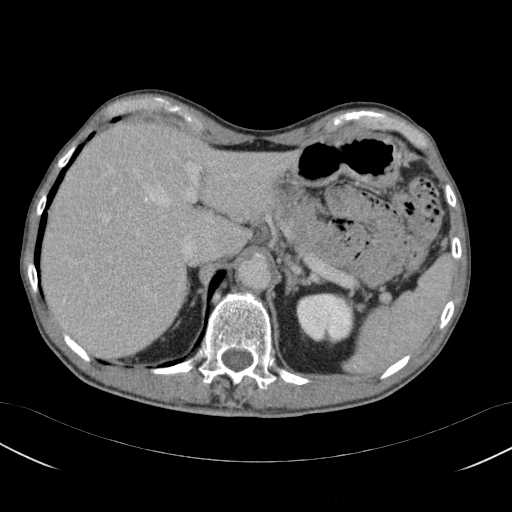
Picture 1: Contrast-enhanced CT, axial slice, soft-tissue window (W 400, L 50).
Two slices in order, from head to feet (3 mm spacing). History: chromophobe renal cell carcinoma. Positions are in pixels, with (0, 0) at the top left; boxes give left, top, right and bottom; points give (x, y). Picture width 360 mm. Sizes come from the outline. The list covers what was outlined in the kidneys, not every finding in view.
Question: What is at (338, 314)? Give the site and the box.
Answer: Left kidney, 4.3 cm in long axis, about 150 HU; <box>296 293 354 343</box>.
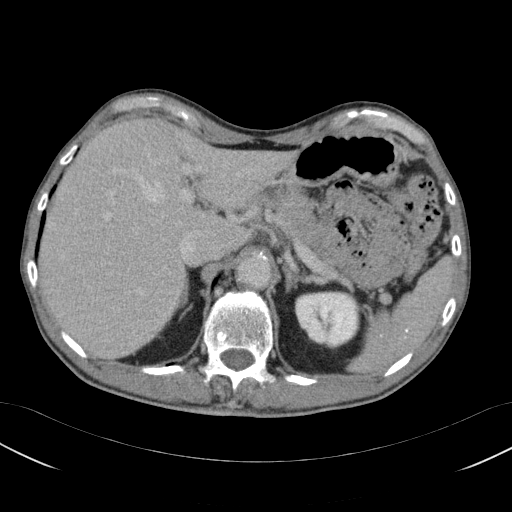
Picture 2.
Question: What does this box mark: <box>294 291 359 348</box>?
Answer: Left kidney, 4.9 cm in long axis, averaging 150 HU.